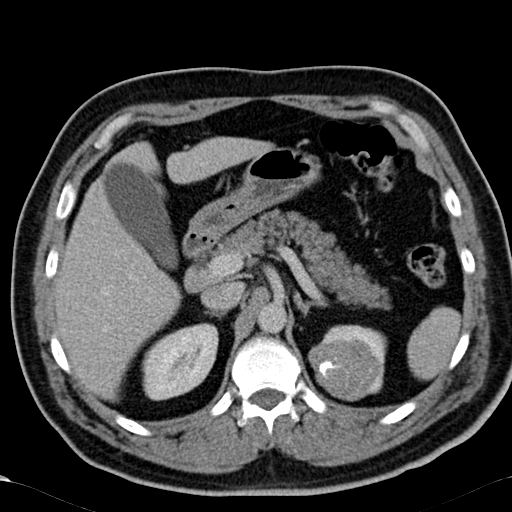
Picture 1: Axial slice of a contrast-enhanced CT, soft-tissue window (W 350, L 50).
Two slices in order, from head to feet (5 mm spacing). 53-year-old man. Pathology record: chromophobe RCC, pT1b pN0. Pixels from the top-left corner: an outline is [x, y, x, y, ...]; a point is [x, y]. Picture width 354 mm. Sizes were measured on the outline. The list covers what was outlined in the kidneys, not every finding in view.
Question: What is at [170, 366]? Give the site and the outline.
Answer: Right kidney, 68 × 43 mm; outline [200, 323, 215, 325, 218, 335, 215, 359, 203, 382, 186, 393, 157, 400, 146, 396, 142, 369, 145, 351, 158, 339, 185, 326].
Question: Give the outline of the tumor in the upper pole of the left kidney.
Answer: Outline [338, 335, 360, 337, 370, 345, 382, 364, 380, 379, 371, 392, 358, 399, 347, 400, 333, 396, 316, 380, 308, 358, 311, 347], 53 × 45 mm.
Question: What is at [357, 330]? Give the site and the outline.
Answer: Left kidney; outline [359, 325, 385, 336, 383, 375, 379, 392, 370, 393, 383, 371, 382, 364, 370, 344, 353, 334, 337, 334, 322, 340, 333, 326].
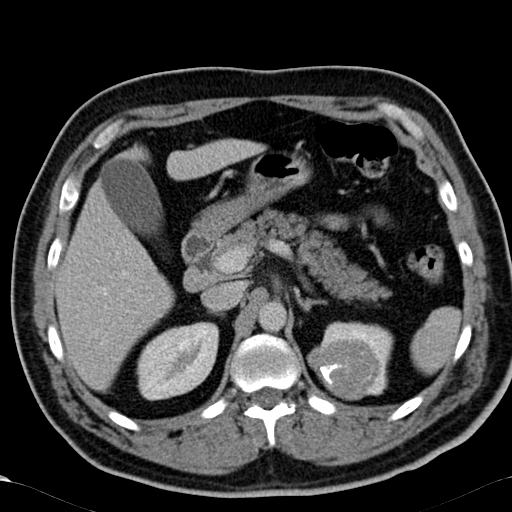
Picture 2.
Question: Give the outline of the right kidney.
Answer: Outline [197, 322, 216, 324, 218, 344, 215, 360, 201, 384, 186, 393, 161, 399, 147, 399, 140, 394, 137, 367, 146, 343, 175, 326], 71 mm in long axis.
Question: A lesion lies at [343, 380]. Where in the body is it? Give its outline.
Answer: Tumor in the upper pole of the left kidney, 52 × 44 mm; outline [337, 337, 361, 338, 370, 344, 379, 359, 380, 374, 367, 394, 360, 398, 346, 399, 336, 396, 325, 388, 309, 365, 307, 357, 312, 348].
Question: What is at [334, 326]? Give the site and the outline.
Answer: Left kidney; outline [336, 321, 378, 324, 392, 334, 393, 345, 386, 366, 387, 384, 382, 393, 368, 394, 382, 370, 380, 361, 370, 344, 353, 335, 337, 336, 321, 343, 326, 326].